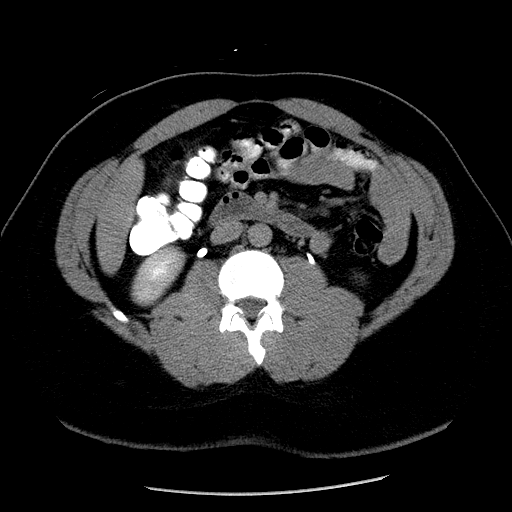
Picture 1: Delayed-phase CT, axial slice, soft-tissue window (W 300, L 70).
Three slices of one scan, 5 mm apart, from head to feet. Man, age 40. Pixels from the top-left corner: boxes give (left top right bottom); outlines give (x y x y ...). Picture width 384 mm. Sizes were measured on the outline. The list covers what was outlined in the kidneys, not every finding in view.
FINDINGS:
1. The right kidney is seen (53 × 29 mm); outline (168 246 179 248 185 254 185 261 165 295 150 306 134 303 131 299 130 287 141 262).
2. The left kidney is seen (7 × 4 mm); box (355 275 363 280).
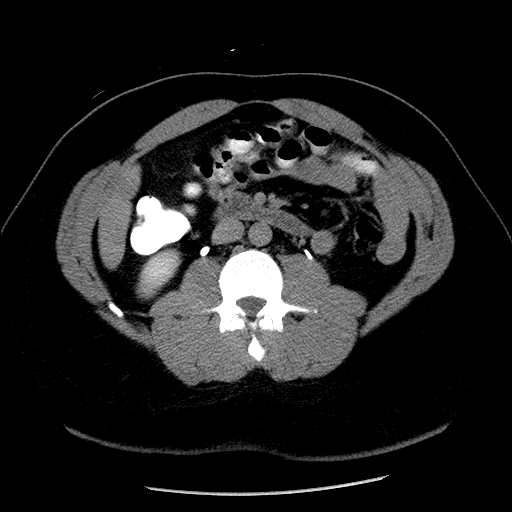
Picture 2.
FINDINGS: Right kidney: 46 × 24 mm; outline (176 249 181 260 174 277 154 297 143 299 138 297 135 287 142 264 149 257 162 250).
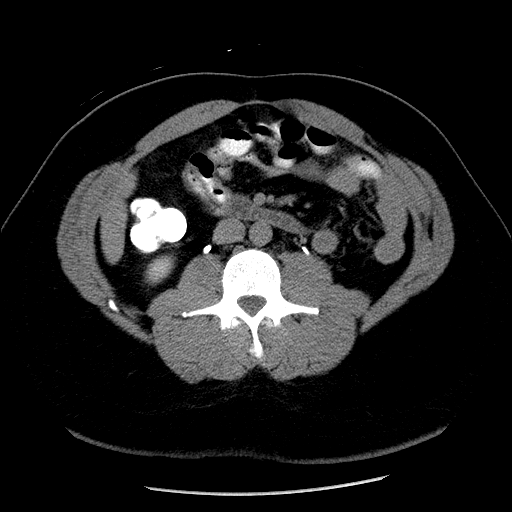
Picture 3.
FINDINGS: Right kidney: 30 × 19 mm; outline (161 254 172 254 175 257 175 265 169 277 153 286 149 286 143 282 143 273 146 265 152 258).